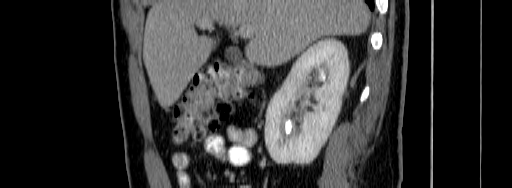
Contrast-enhanced CT, sagittal reformat, soft-tissue window (W 400, L 90).
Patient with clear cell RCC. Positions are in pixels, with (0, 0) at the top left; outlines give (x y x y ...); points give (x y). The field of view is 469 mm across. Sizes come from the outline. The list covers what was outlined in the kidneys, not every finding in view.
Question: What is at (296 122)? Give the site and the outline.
Answer: Right kidney, 127 × 64 mm; outline (321 38 336 38 347 49 350 73 336 122 318 154 307 165 297 165 291 162 283 165 275 162 265 145 265 113 269 101 299 54).